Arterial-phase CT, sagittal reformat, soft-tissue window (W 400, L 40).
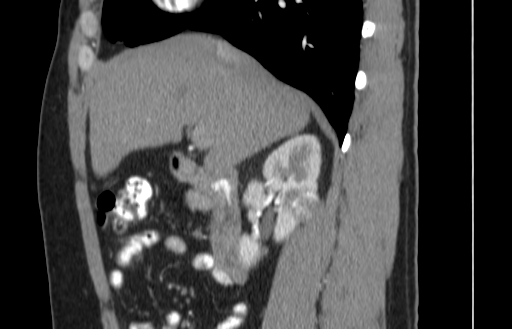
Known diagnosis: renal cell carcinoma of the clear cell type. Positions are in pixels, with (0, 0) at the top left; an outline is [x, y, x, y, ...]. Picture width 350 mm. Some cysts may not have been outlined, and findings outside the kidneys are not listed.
- Right kidney (part 1 of 2): 26 × 19 mm; outline [245, 232, 247, 234, 259, 234, 262, 245, 266, 250, 266, 254, 263, 256, 262, 258, 260, 260, 257, 265, 251, 268, 246, 267, 240, 259, 238, 251, 239, 237, 240, 234]
- Right kidney (part 2 of 2): outline [308, 133, 317, 136, 322, 152, 317, 181, 318, 196, 315, 189, 299, 190, 290, 200, 290, 207, 297, 220, 301, 221, 283, 242, 274, 242, 271, 234, 262, 231, 261, 218, 244, 207, 242, 196, 249, 181, 261, 176, 262, 165, 273, 149, 291, 137]